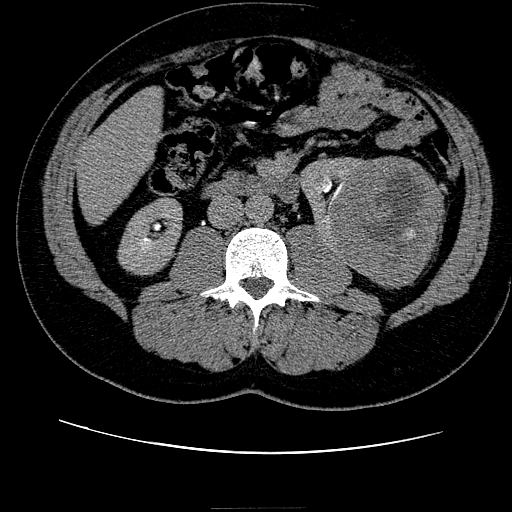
Picture 1: Contrast-enhanced CT (delayed phase), axial slice, soft-tissue window, mean of 5 thin slices.
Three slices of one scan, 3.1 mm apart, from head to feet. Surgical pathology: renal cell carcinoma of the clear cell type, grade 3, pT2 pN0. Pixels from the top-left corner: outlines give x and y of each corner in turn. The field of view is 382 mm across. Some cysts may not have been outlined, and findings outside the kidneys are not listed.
The picture shows the right kidney, 65 × 42 mm; <outline>158 198 174 198 182 208 182 227 174 255 163 268 152 274 136 274 126 270 119 262 118 249 132 215</outline>. The picture shows the left kidney, <outline>342 156 361 159 344 174 330 205 324 226 317 232 311 206 301 187 301 171 309 163 322 158</outline>. Left renal mass: 101 mm in long axis; <outline>386 156 411 159 433 177 443 196 444 219 431 256 412 283 398 289 386 289 359 273 324 245 317 232 324 226 330 205 344 174 361 160</outline>.
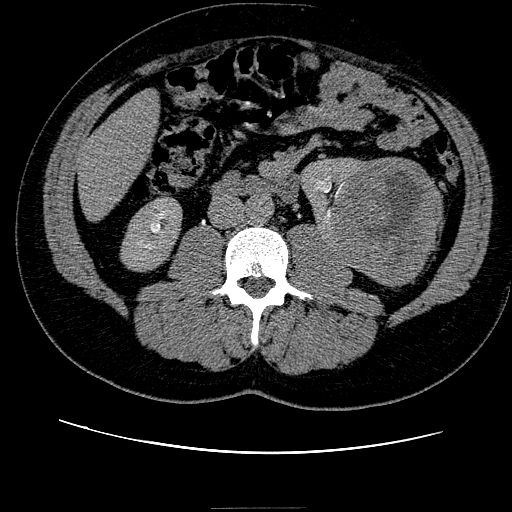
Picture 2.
The right kidney is seen (63 × 38 mm); <outline>156 198 174 198 182 210 181 227 168 259 152 270 128 269 120 258 120 248 130 219 142 206</outline>. Left kidney: <outline>349 157 361 160 340 182 323 228 320 231 311 206 302 189 302 170 310 162 324 158</outline>. The picture shows a left renal mass, 99 × 94 mm; <outline>385 157 400 157 419 163 433 179 442 196 443 218 436 231 435 247 413 282 393 287 379 283 347 265 331 250 320 232 343 177 360 161</outline>.
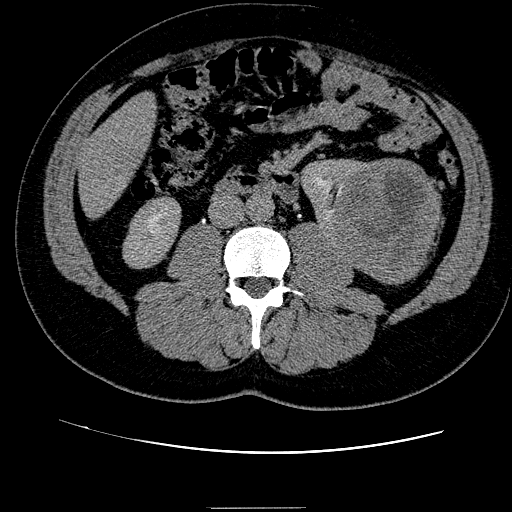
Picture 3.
The right kidney is seen (61 × 36 mm); <outline>165 196 176 199 181 208 180 224 166 257 149 267 129 266 123 258 122 246 131 218 153 198</outline>. The left kidney is seen; <outline>343 158 361 161 340 181 327 218 320 228 313 208 302 187 302 169 317 160</outline>. The picture shows a left renal mass, 96 × 93 mm; <outline>385 158 410 160 431 178 440 195 441 216 427 261 414 278 397 285 382 283 344 262 330 247 321 230 340 182 361 162</outline>.